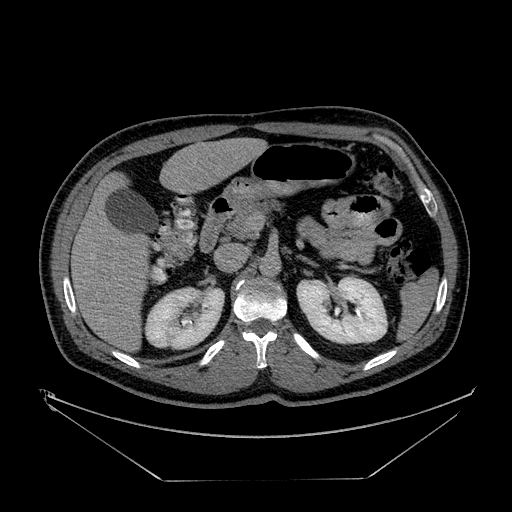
Contrast-enhanced CT, axial slice, soft-tissue window (W 400, L 90).
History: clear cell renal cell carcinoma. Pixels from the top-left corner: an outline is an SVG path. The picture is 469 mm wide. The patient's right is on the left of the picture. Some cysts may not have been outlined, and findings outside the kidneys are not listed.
The right kidney is seen (83 × 55 mm); outline M212 286L223 291V309L213 331L198 344L187 349L176 350L170 347H156L147 341L145 333L147 314L161 296L184 287L202 289Z. The picture shows the left kidney, 93 × 65 mm; outline M347 276L365 280L376 288L386 313V332L377 341L343 344L328 340L310 327L296 296L297 283L304 279L336 283Z.